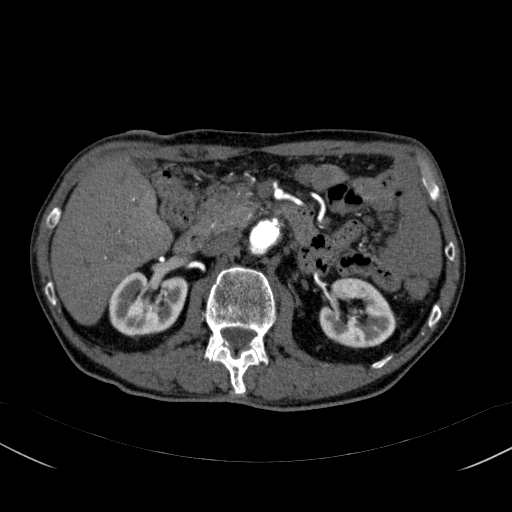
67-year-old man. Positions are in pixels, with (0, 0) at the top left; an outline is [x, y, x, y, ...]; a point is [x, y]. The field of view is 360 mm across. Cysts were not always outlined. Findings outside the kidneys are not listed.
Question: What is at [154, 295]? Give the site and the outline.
Answer: Right kidney, 6.1 × 4.7 cm; outline [139, 272, 147, 278, 160, 275, 185, 279, 186, 298, 170, 327, 141, 335, 128, 335, 116, 330, 110, 320, 109, 305, 114, 288, 126, 275].
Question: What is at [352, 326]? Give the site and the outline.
Answer: Left kidney, 5.6 × 4.7 cm; outline [336, 279, 364, 280, 378, 289, 393, 312, 395, 326, 394, 332, 379, 345, 361, 348, 346, 346, 327, 337, 322, 331, 319, 315, 326, 304, 324, 294].
Contrast-enhanced CT (arterial phase), axial slice, soft-tissue window (W 450, L 110), mean of 3 thin slices.